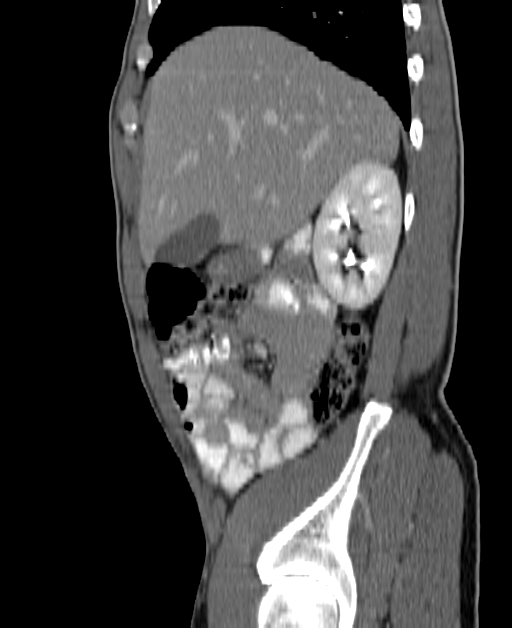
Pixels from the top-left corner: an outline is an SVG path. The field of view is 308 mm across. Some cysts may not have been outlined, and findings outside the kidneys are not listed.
Right kidney: 92 mm in long axis; outline M360 159H375L390 166L397 175L402 196V226L387 282L378 298L364 308H345L330 298L315 272L312 257L314 225L320 206L340 175Z.
Contrast-enhanced CT, sagittal reformat, soft-tissue window.